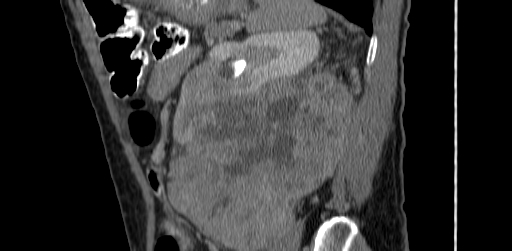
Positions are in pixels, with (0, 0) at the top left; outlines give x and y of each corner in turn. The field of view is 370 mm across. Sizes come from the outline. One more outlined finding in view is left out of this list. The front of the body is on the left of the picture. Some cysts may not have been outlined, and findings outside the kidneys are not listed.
Left kidney: mean 145 HU; <outline>305 29 316 33 319 43 317 54 299 72 271 77 250 89 238 87 218 75 191 76 187 78 186 87 178 103 186 76 217 43 229 40 239 41 249 35 271 31</outline>.
Sagittal reformat of a delayed-phase CT, soft-tissue window (W 450, L 110).